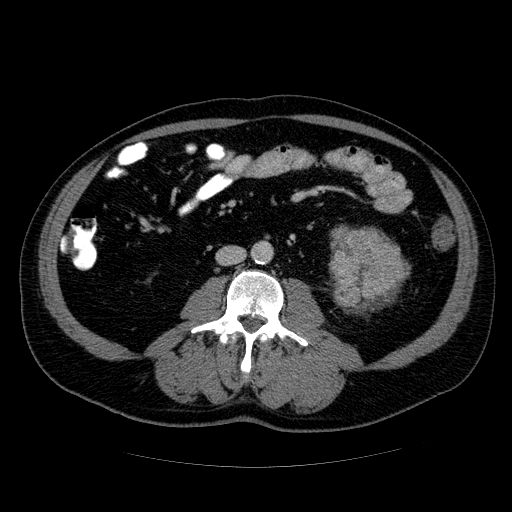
Picture 1: Contrast-enhanced CT (venous phase), axial slice, soft-tissue window (W 400, L 90).
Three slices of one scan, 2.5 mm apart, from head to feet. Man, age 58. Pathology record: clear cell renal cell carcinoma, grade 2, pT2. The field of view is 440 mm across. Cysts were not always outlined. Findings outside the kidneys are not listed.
FINDINGS: A mass in the left kidney is seen (82 × 74 mm).
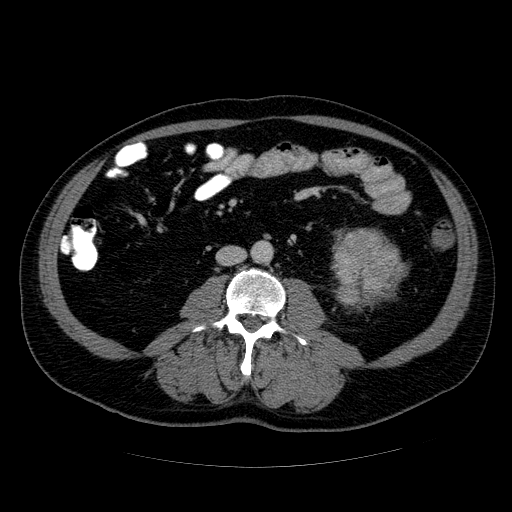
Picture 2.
FINDINGS: Mass in the left kidney: 79 mm in long axis.
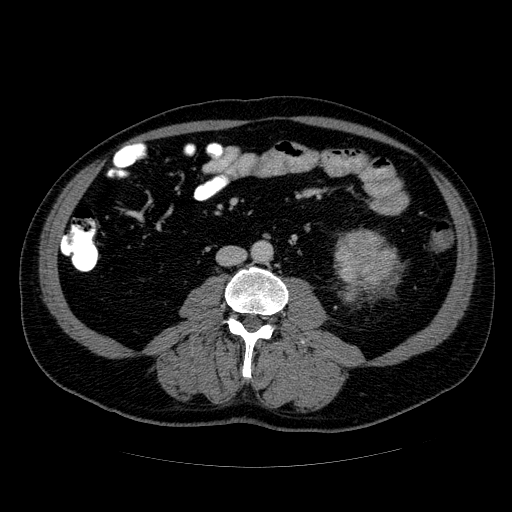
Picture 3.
FINDINGS: The picture shows a mass in the left kidney, 72 × 65 mm.